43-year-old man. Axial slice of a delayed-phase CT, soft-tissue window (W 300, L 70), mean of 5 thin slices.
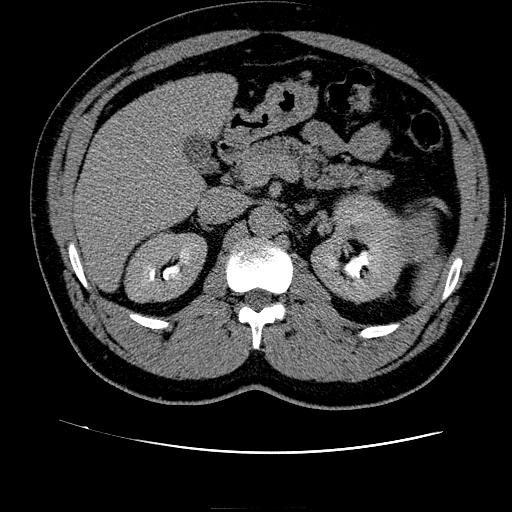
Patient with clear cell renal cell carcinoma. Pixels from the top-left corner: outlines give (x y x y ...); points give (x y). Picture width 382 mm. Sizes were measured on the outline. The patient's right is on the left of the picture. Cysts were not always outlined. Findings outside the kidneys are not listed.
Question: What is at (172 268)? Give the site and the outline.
Answer: Right kidney, 72 × 48 mm, averaging 95 HU; outline (167 232 195 233 205 239 205 259 186 292 163 302 139 303 128 296 125 285 127 267 143 243).
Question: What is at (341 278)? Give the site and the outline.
Answer: Left kidney, 83 × 70 mm, mean 95 HU; outline (363 194 381 203 390 216 387 227 389 246 404 262 390 292 377 299 357 304 329 291 316 274 311 255 316 245 330 236 331 219 336 202 350 195).
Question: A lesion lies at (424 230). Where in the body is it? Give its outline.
Answer: Outer part of the mass in the left kidney, 46 × 42 mm; outline (430 208 434 214 437 245 429 255 405 262 390 246 387 227 390 216 388 210 393 212 397 218 405 218).